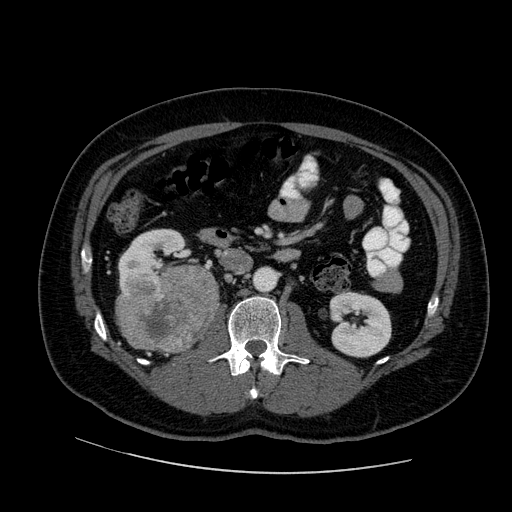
Picture 1: Axial slice of a contrast-enhanced CT, soft-tissue window (W 450, L 110). 412 mm wide.
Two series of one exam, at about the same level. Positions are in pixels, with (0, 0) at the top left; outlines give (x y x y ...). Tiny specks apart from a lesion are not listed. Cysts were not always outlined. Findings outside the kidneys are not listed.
| Finding | Details | Position |
|---|---|---|
| Right kidney | about 170 HU | outline (157 228 171 228 184 236 191 251 189 257 195 258 196 264 168 266 158 273 136 273 120 291 118 259 133 238) |
| Region outlined for the tumor in the right kidney | – | outline (186 264 198 264 212 272 218 285 219 305 203 337 192 347 177 353 135 349 121 335 115 319 115 302 117 295 132 276 144 273 159 274 165 268) |
| Left kidney | 58 × 52 mm, about 185 HU | outline (351 292 369 295 381 302 389 314 391 329 390 338 383 349 366 357 351 356 336 349 332 342 332 334 338 322 331 318 330 301 334 296) |
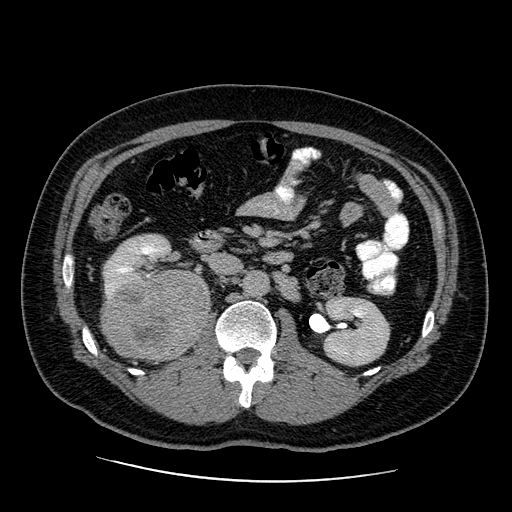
Picture 2: Axial slice of a delayed-phase CT, soft-tissue window (W 360, L 60). 397 mm wide.
| Finding | Details | Position |
|---|---|---|
| Right kidney | – | outline (144 233 161 234 168 240 172 250 178 253 179 261 184 263 185 269 164 269 146 278 136 275 117 282 104 299 104 261 128 238) |
| Region outlined for the tumor in the right kidney | – | outline (164 270 187 270 206 282 211 303 207 323 199 339 178 357 164 361 122 357 105 339 100 326 100 312 104 300 118 282 133 276 146 279) |
| Left kidney | 59 × 54 mm, about 125 HU | outline (335 297 361 298 377 307 390 329 382 355 359 366 344 365 327 356 323 342 326 335 335 330 336 322 325 313 328 300) |
Pathology of the tumor in the right kidney: clear cell RCC.